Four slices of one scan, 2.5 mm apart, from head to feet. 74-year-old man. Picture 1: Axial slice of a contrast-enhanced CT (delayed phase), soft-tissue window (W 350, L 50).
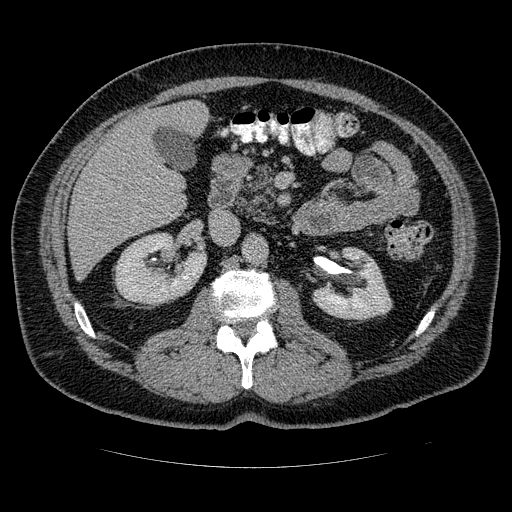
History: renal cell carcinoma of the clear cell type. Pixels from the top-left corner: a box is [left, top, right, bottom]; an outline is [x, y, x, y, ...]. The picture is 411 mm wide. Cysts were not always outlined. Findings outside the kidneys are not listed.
Right kidney: 7.8 cm in long axis; outline [166, 233, 182, 242, 177, 250, 181, 260, 194, 249, 206, 252, 206, 265, 192, 289, 170, 302, 153, 306, 129, 301, 121, 296, 115, 285, 114, 266, 121, 252, 145, 235]. The left kidney is seen (6.5 × 5.8 cm); outline [349, 247, 361, 249, 376, 263, 392, 304, 391, 309, 384, 315, 365, 320, 342, 319, 328, 314, 313, 301, 312, 292, 327, 279, 321, 278, 320, 273, 342, 249]. A left renal cyst is seen (0.9 × 0.8 cm); box [357, 257, 366, 267].
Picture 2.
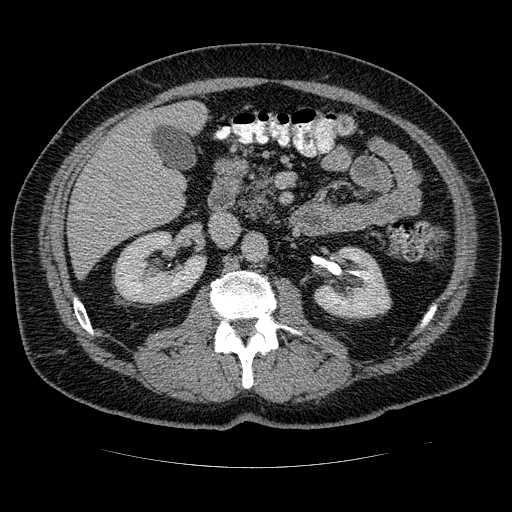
The picture shows the right kidney, 7.8 × 5.7 cm, mean 105 HU; outline [163, 231, 182, 242, 183, 246, 178, 249, 170, 269, 175, 266, 176, 260, 183, 262, 194, 251, 205, 255, 204, 270, 192, 288, 163, 303, 154, 305, 126, 300, 117, 291, 113, 281, 113, 266, 121, 250, 142, 235]. Left kidney: 6.4 × 5.9 cm; outline [345, 247, 362, 249, 374, 259, 391, 298, 391, 306, 385, 313, 370, 318, 347, 319, 330, 314, 317, 305, 313, 296, 315, 289, 324, 283, 325, 278, 321, 276, 321, 272, 339, 249].
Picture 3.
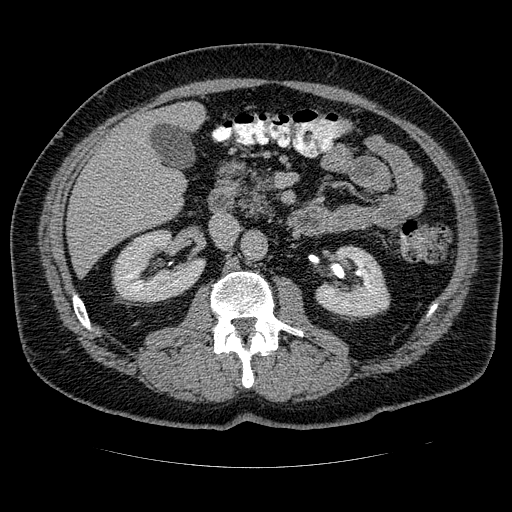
The picture shows the right kidney, 7.7 × 5.6 cm, averaging 105 HU; outline [155, 230, 168, 230, 183, 246, 173, 256, 162, 252, 153, 259, 160, 258, 166, 262, 173, 258, 174, 262, 168, 267, 170, 269, 184, 262, 190, 253, 205, 260, 202, 272, 192, 286, 161, 301, 147, 303, 123, 299, 112, 282, 112, 267, 121, 250, 135, 236]. Left kidney: 6.3 × 5.8 cm; outline [352, 246, 363, 249, 375, 258, 390, 296, 386, 310, 373, 316, 357, 318, 336, 314, 317, 302, 315, 294, 324, 281, 333, 280, 321, 273, 336, 249].
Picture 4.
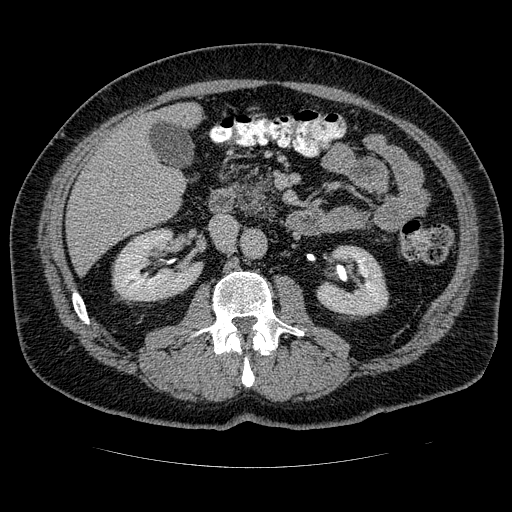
The picture shows the right kidney, 7.6 cm in long axis; outline [160, 228, 170, 229, 183, 245, 176, 253, 168, 252, 164, 258, 176, 257, 180, 261, 189, 254, 193, 261, 203, 263, 200, 275, 188, 289, 161, 300, 122, 299, 114, 290, 111, 281, 112, 264, 121, 249, 136, 235]. Left kidney: 6.3 cm in long axis; outline [347, 245, 359, 247, 375, 258, 383, 273, 389, 293, 388, 303, 382, 310, 375, 314, 358, 317, 335, 312, 321, 305, 317, 297, 317, 290, 322, 281, 332, 281, 349, 292, 355, 288, 351, 278, 345, 282, 328, 278, 323, 274, 328, 266, 329, 255, 337, 247].